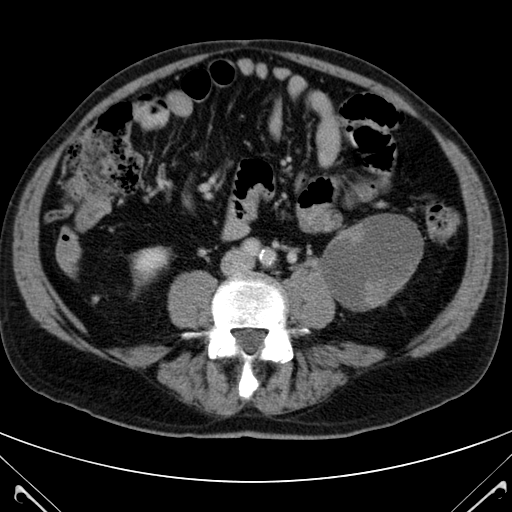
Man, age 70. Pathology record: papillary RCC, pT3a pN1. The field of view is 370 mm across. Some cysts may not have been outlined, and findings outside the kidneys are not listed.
FINDINGS:
1. Right kidney: 36 × 24 mm.
2. A mass in the left kidney is seen (80 × 61 mm).
Contrast-enhanced CT (venous phase), axial slice, soft-tissue window (W 350, L 50).